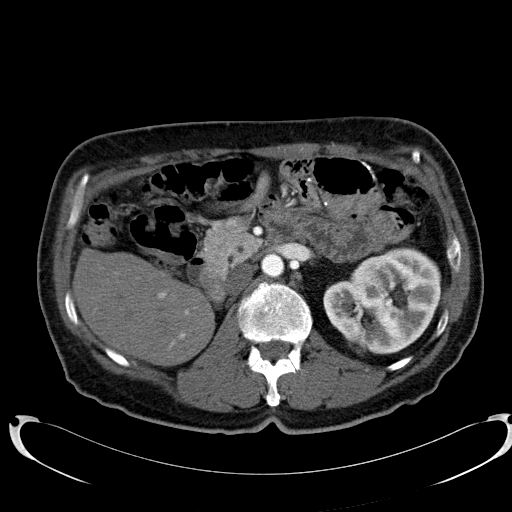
Picture 1: Axial slice of an arterial-phase CT, soft-tissue window (W 400, L 90).
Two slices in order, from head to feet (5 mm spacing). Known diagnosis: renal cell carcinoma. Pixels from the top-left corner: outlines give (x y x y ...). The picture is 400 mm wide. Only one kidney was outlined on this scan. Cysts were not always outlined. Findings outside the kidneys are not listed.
[{"finding": "region outlined as a mass in the upper pole of the left kidney", "outline": "(360 341 368 345 368 349 365 353 358 355 349 347 348 342)"}, {"finding": "left kidney", "details": "96 mm in long axis", "outline": "(397 248 415 249 435 262 440 274 440 298 430 322 420 336 406 347 389 353 374 353 368 350 368 345 363 341 347 341 330 323 325 313 323 299 325 290 336 282 348 279 361 261)"}]
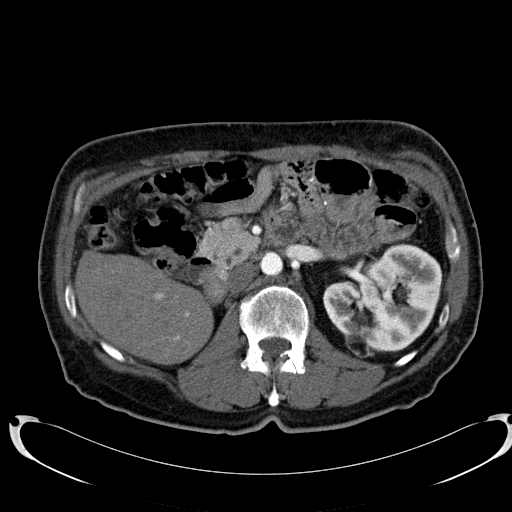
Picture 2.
[{"finding": "region outlined as a mass in the upper pole of the left kidney", "outline": "(352 332 359 333 366 339 369 351 367 357 365 358 360 358 356 356 348 349 346 343 346 337 349 333)"}, {"finding": "left kidney", "details": "97 × 73 mm", "outline": "(392 246 416 246 438 261 442 275 434 313 424 330 406 347 389 351 369 347 366 339 359 332 351 331 344 336 331 323 325 311 323 297 325 288 335 282 351 280 348 275 352 268 379 257)"}]